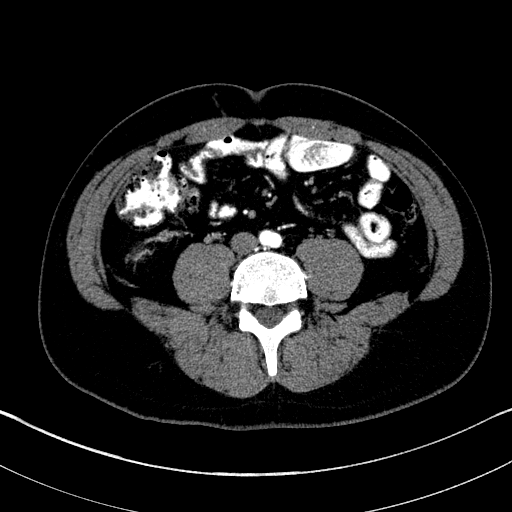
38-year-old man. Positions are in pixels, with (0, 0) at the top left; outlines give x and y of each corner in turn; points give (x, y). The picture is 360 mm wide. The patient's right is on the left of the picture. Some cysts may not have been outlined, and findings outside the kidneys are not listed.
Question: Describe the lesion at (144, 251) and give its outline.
Answer: Outer part of the right renal mass, 1.2 cm in long axis; <outline>146 250 149 252 138 259 134 260 133 258 135 253</outline>.
Arterial-phase CT, axial slice, soft-tissue window (W 300, L 70).